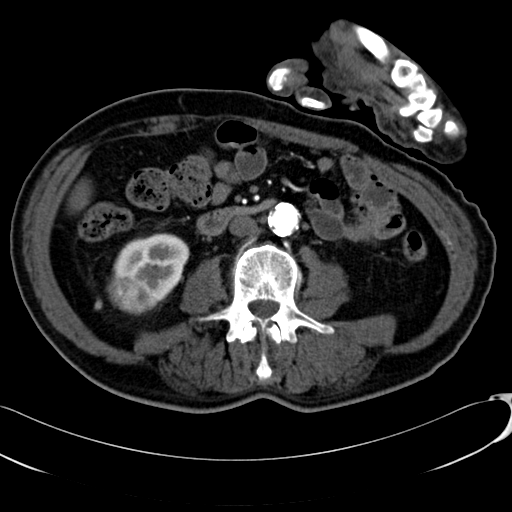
Contrast-enhanced CT (arterial phase), axial slice, soft-tissue window (W 450, L 110).
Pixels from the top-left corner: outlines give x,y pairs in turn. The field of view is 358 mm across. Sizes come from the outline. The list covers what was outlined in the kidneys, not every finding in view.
The outer part of the tumor in the right kidney is seen (23 mm in long axis); outline (119,279,131,280,139,285,139,292,136,298,123,306,113,305,107,291,108,283). Right kidney: 67 × 48 mm; outline (156,233,173,234,186,241,189,255,181,278,157,307,138,314,117,308,136,298,140,292,139,284,131,279,119,278,108,283,115,258,125,243).